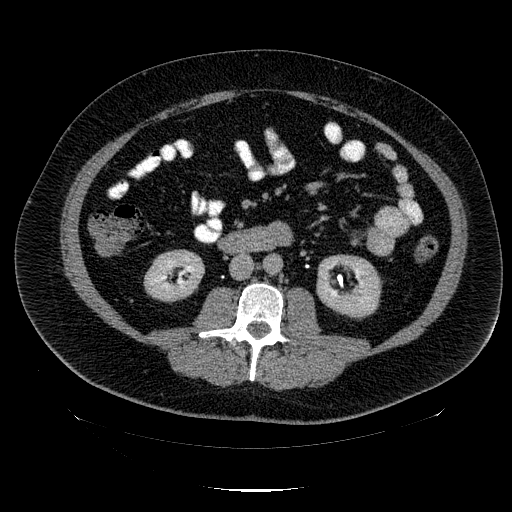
Picture 1: Axial slice of a contrast-enhanced CT, soft-tissue window (W 360, L 60).
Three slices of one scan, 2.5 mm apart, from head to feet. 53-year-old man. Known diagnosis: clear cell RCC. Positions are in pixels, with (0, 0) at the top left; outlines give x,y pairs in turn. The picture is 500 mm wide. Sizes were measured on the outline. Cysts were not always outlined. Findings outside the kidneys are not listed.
- Right kidney: 64 × 50 mm, mean 110 HU; outline (182,249,200,257,204,273,197,288,190,295,165,302,145,292,143,283,145,274,158,255)
- Left kidney: 72 × 60 mm, mean 110 HU; outline (348,254,362,257,375,267,382,283,379,305,375,312,362,318,353,318,336,312,320,301,316,291,317,269,324,258)
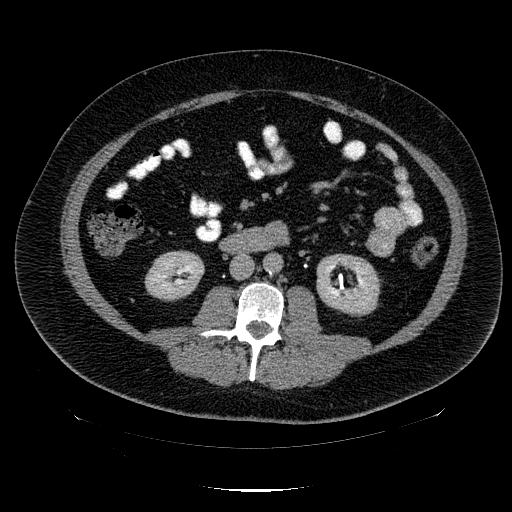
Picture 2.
- Right kidney: 63 mm in long axis, averaging 110 HU; outline (175,250,197,254,203,262,204,270,195,289,187,296,165,301,148,294,145,287,145,275,156,258)
- Left kidney: 72 × 59 mm, about 115 HU; outline (334,254,351,254,365,259,372,264,380,281,378,304,372,312,362,316,350,316,327,306,320,299,316,286,317,266,323,257)
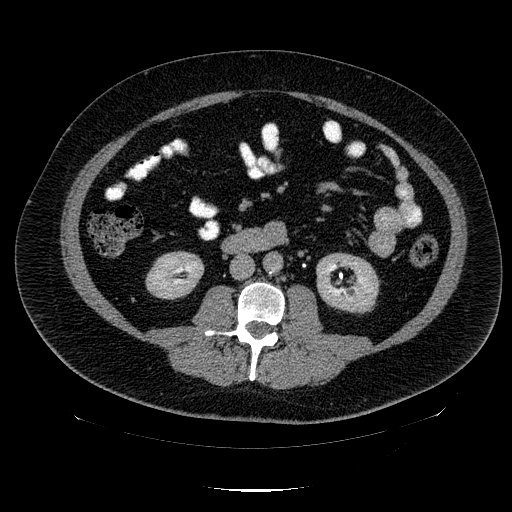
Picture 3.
- Right kidney: 61 × 46 mm, about 110 HU; outline (175,251,183,251,200,257,203,264,203,273,196,286,186,295,174,299,164,299,148,292,145,279,158,257)
- Left kidney: 71 mm in long axis, averaging 110 HU; outline (340,252,369,262,379,281,379,292,373,309,359,313,328,306,317,289,316,268,319,259)